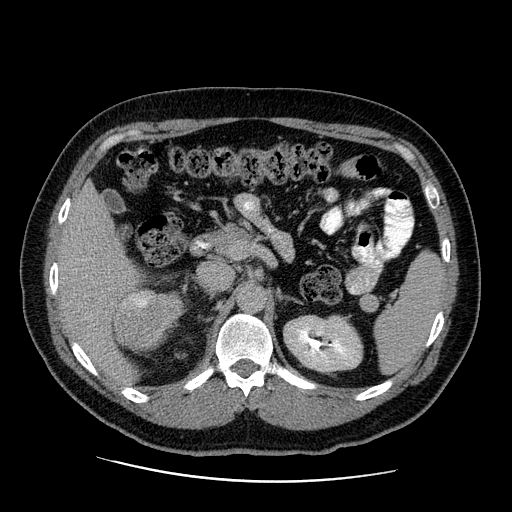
Picture 1: Delayed-phase CT, axial slice, soft-tissue window.
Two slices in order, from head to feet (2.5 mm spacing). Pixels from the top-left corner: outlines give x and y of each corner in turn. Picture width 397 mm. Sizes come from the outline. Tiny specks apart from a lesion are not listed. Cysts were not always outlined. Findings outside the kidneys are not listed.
FINDINGS:
1. The right kidney is seen; <outline>150 289 166 293 152 295 143 306 116 312 122 299 135 291</outline>.
2. The outer part of the region outlined for the tumor in the right kidney is seen; <outline>171 292 178 294 184 310 167 330 165 340 156 349 138 353 118 342 113 325 118 311 143 306 152 295</outline>.
3. The picture shows the left kidney, 6.7 × 4.7 cm; <outline>302 315 346 317 360 338 362 359 352 369 325 373 302 365 287 348 282 335 283 325</outline>.
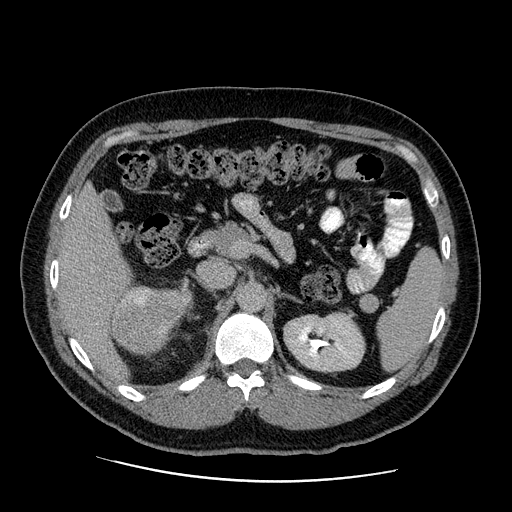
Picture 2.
FINDINGS:
1. The right kidney (part 1 of 2) is seen; <outline>145 285 157 288 145 295 139 302 114 310 120 297 133 286</outline>.
2. Right kidney (part 2 of 2): <outline>183 281 187 282 192 293 192 301 187 297 187 294 171 289 178 287</outline>.
3. The region outlined for the tumor in the right kidney is seen; <outline>166 288 187 295 191 302 189 310 173 328 172 337 165 348 147 356 135 355 119 345 112 337 112 317 117 309 139 303 145 295 156 289</outline>.
4. The picture shows the left kidney, 6.7 × 5.0 cm; <outline>337 311 352 312 364 338 365 350 359 365 352 369 333 372 309 369 295 359 283 340 283 326 293 318 307 314 324 317</outline>.